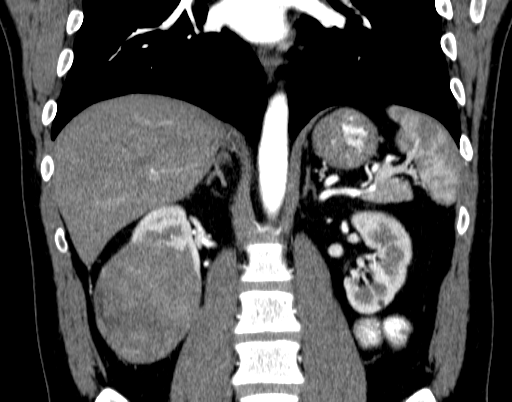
Coronal reformat of a contrast-enhanced CT (arterial phase), soft-tissue window.
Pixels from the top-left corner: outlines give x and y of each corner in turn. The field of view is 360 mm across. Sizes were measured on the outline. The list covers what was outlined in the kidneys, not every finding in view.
The picture shows a mass in the right kidney, 89 × 74 mm; <outline>146 240 161 241 191 259 201 279 199 302 188 331 169 353 149 363 131 363 117 357 98 329 94 292 102 267 126 244</outline>. Right kidney: <outline>170 205 181 206 185 210 197 245 199 273 195 269 191 259 181 250 161 241 146 240 128 243 135 224 142 216 157 207</outline>. The left kidney is seen (73 mm in long axis); <outline>356 212 383 212 395 217 409 234 411 241 412 256 406 267 404 282 393 300 384 307 384 300 378 300 377 304 382 309 374 313 359 313 354 309 343 283 345 277 356 273 365 276 371 282 368 271 370 264 378 262 380 260 375 250 366 245 351 222 351 216</outline>.
The mass in the right kidney proved to be chromophobe RCC.